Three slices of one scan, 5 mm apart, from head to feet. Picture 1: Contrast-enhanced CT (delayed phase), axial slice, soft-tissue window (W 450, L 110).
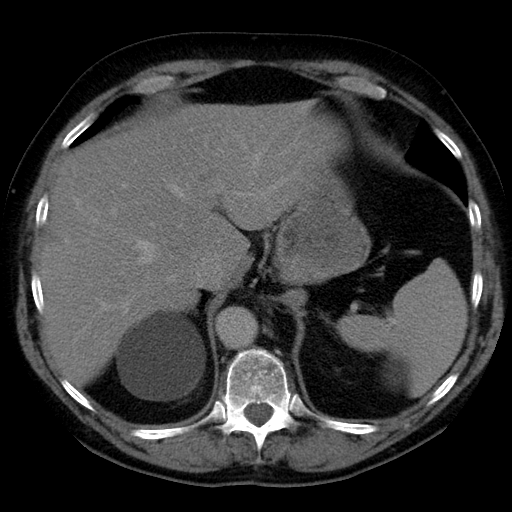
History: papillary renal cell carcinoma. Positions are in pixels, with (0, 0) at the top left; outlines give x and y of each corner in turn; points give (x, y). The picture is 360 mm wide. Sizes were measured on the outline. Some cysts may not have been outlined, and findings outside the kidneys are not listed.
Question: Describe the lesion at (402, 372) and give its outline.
Answer: Outer part of the mass in the left kidney, 2.6 × 2.1 cm; <outline>389 354 403 357 410 364 409 383 404 387 397 388 388 386 387 379 383 374</outline>.
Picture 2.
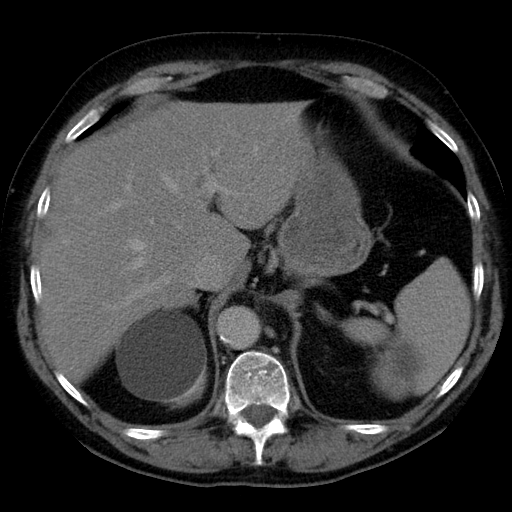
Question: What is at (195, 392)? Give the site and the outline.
Answer: Right kidney, about 80 HU; <outline>205 369 205 379 202 391 194 400 182 404 165 402 186 394 194 386</outline>.
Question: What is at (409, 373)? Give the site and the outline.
Answer: Edge of the mass in the left kidney, 4.5 × 3.7 cm; <outline>392 337 410 342 420 356 422 364 420 389 414 395 399 400 383 396 375 390 370 379 373 351</outline>.
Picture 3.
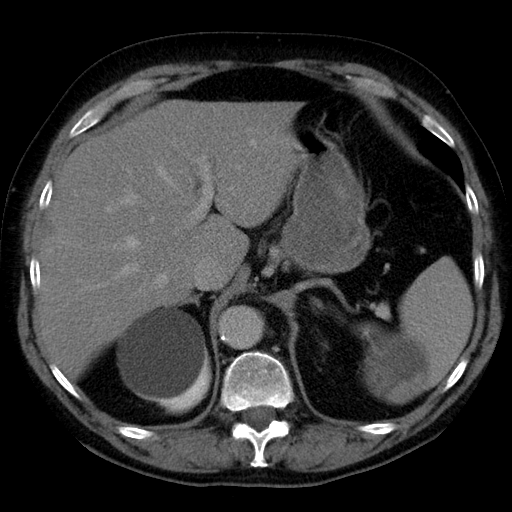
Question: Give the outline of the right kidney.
Answer: <outline>207 353 211 373 209 388 205 398 190 410 179 414 167 413 157 403 139 396 171 399 183 394 197 379</outline>, averaging 160 HU.
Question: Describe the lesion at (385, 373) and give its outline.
Answer: Mass in the left kidney, 5.7 cm in long axis, about 45 HU; <outline>378 327 388 332 399 331 417 341 426 351 429 360 433 384 422 394 402 404 388 403 374 396 362 380 363 363 370 334</outline>.